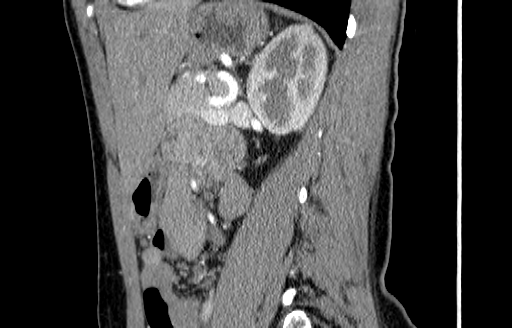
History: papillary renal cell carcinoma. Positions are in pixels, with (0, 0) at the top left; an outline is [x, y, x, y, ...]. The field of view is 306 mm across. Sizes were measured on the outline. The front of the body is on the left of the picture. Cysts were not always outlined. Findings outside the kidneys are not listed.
The left kidney is seen (7.1 cm in long axis); outline [309, 21, 313, 23, 326, 50, 328, 60, 324, 85, 313, 114, 301, 131, 279, 135, 272, 133, 263, 126, 247, 98, 247, 77, 257, 54, 272, 38, 290, 25].
Arterial-phase CT, sagittal reformat, soft-tissue window.